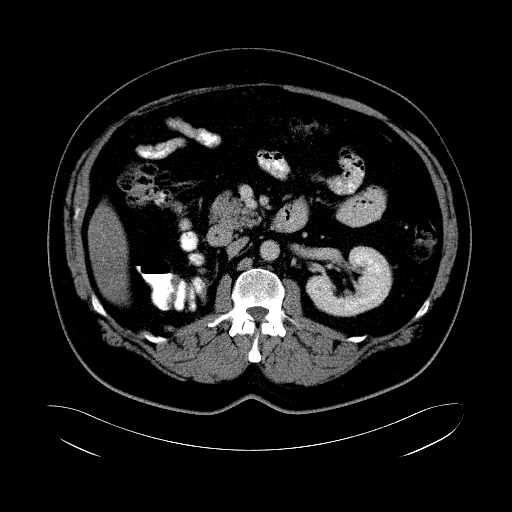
Axial slice of a contrast-enhanced CT (venous phase), soft-tissue window.
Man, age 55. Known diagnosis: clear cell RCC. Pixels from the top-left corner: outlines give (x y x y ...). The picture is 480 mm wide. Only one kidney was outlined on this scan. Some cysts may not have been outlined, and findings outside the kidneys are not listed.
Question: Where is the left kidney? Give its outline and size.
Answer: Outline (355 246 367 246 377 250 388 263 392 279 389 292 380 305 351 316 326 313 314 305 306 292 306 283 309 277 324 269 335 286 336 294 344 290 353 292 353 280 356 280 359 274 354 271 348 273 342 269 335 269 332 267 342 260 347 260 350 250), 8.3 × 6.2 cm.